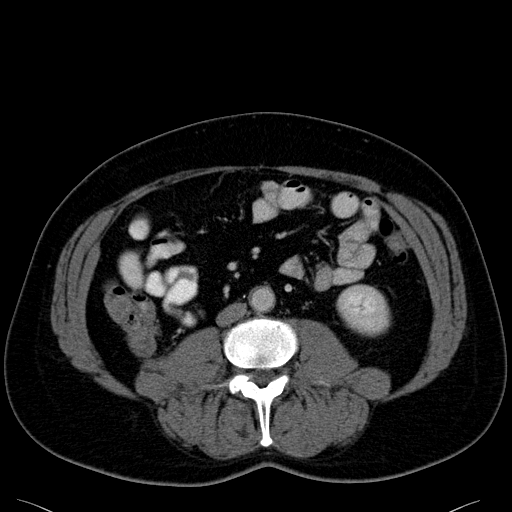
Picture 1: Venous-phase CT, axial slice, soft-tissue window.
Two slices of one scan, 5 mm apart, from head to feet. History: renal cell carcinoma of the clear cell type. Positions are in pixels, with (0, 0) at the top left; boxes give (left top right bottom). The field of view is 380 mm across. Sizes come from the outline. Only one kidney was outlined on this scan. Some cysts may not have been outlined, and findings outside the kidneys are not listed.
- Left kidney: 45 mm in long axis; box (335 284 391 337)
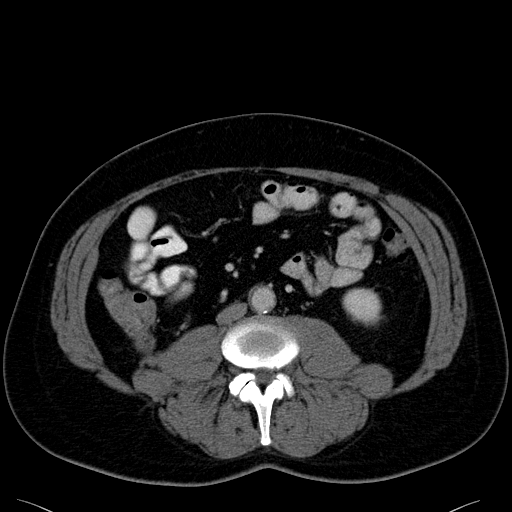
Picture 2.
- Left kidney: 33 × 27 mm; box (342 288 382 325)